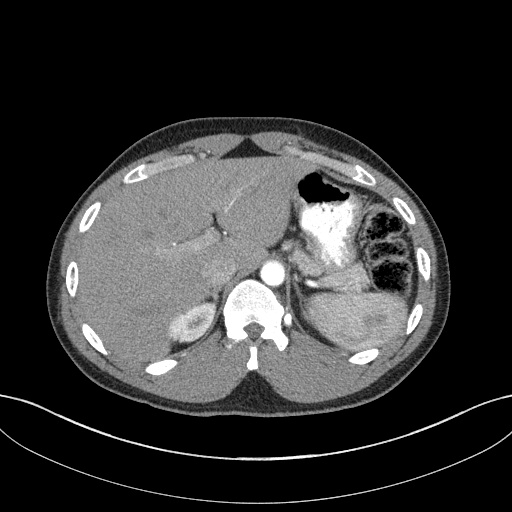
Picture 1: Arterial-phase CT, axial slice, soft-tissue window (W 400, L 40).
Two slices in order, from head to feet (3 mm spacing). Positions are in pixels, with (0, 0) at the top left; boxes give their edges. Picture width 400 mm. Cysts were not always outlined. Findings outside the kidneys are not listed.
- Right kidney: 44 mm in long axis, mean 140 HU; box (left=168, top=302, right=215, bottom=342)
- Left kidney: 10 mm in long axis; box (left=302, top=310, right=308, bottom=320)
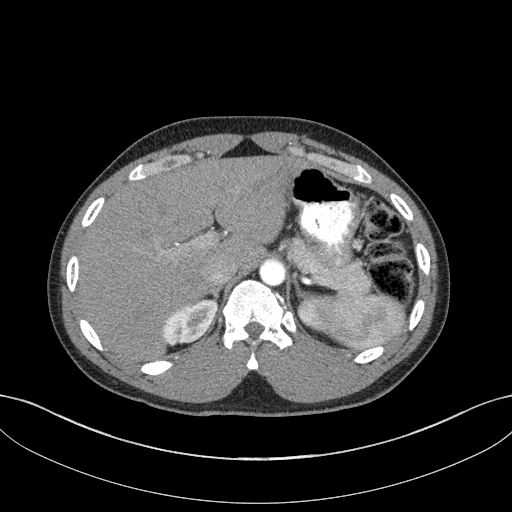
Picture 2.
- Right kidney: 51 × 28 mm; box (left=162, top=300, right=217, bottom=345)
- Left kidney: 29 × 17 mm, mean 125 HU; box (left=298, top=297, right=323, bottom=330)